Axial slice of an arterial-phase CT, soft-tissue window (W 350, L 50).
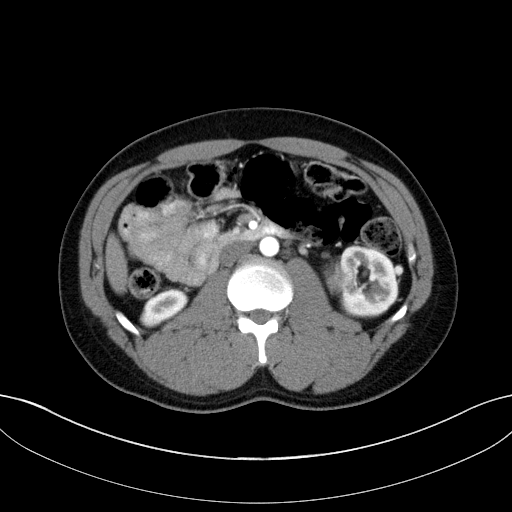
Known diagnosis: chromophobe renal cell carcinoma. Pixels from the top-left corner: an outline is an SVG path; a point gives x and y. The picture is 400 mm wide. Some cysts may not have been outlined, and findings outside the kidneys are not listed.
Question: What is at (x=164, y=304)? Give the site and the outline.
Answer: Right kidney, 42 × 22 mm; outline M175 289L180 290L186 296L187 300L185 305L173 317L153 326H146L140 323V316L146 301L158 293Z.
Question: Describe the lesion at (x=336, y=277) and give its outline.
Answer: Edge of the left renal mass, 26 × 19 mm; outline M332 263H338L348 274L347 286L339 294L330 293L325 282V267Z.
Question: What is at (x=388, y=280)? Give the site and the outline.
Answer: Left kidney, 59 × 48 mm; outline M349 246H361L382 252L394 265L396 300L379 315L357 317L346 313L341 307L339 296L347 286L349 274L338 262L342 252Z.